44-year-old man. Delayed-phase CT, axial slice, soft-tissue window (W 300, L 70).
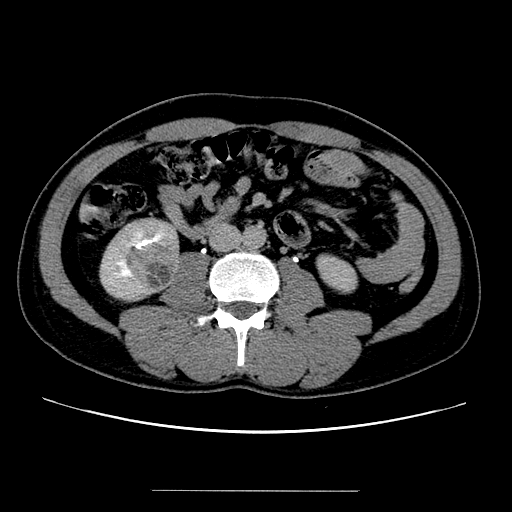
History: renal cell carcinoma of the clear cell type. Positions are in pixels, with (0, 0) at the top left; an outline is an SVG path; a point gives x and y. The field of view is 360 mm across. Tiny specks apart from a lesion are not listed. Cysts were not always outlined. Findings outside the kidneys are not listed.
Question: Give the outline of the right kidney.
Answer: Outline M151 216L169 222L175 228L178 238L177 263L167 247L155 242L134 250L129 256V270L136 281L148 290H161L132 302L113 298L100 283L99 267L104 250L118 229L133 220Z, averaging 130 HU.
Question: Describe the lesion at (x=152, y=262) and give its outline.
Answer: Right renal mass, 36 × 32 mm, mean 70 HU; outline M154 243L167 247L177 265L173 281L158 290H151L140 285L133 277L130 269L131 253Z.
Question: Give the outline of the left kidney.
Answer: Outline M319 254H331L350 263L354 269L357 278L356 288L353 292L349 293H340L327 286L322 282L316 265V259Z, 36 mm in long axis, mean 105 HU.